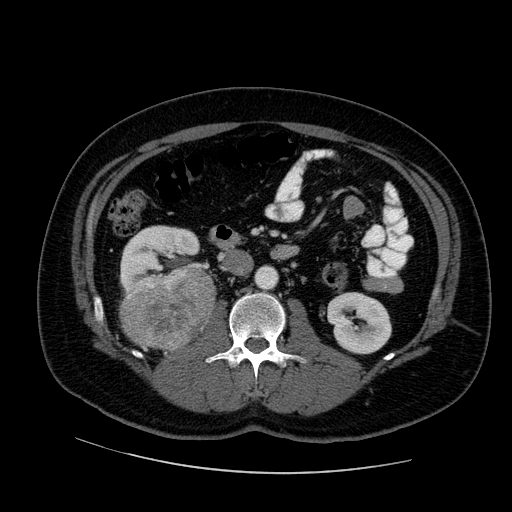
Picture 1: Axial slice of a contrast-enhanced CT, soft-tissue window (W 450, L 110). 412 mm wide.
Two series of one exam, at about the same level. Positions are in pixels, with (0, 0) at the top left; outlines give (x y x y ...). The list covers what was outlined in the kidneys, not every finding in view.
| Finding | Details | Position |
|---|---|---|
| Right kidney | 7.4 × 4.5 cm | outline (161 225 185 228 196 235 199 250 190 257 201 263 201 267 184 267 166 274 149 275 135 282 125 293 119 281 119 265 125 245 136 233 145 227) |
| Region outlined for the mass in the right kidney | – | outline (184 268 201 268 212 277 216 293 209 320 201 334 182 348 173 351 142 348 133 344 122 331 118 316 119 304 139 280) |
| Left kidney | 5.6 × 4.7 cm, mean 175 HU | outline (345 293 358 293 377 300 387 311 389 317 390 334 386 342 380 348 368 353 352 352 339 346 334 335 334 325 328 322 327 317 327 308 330 300) |
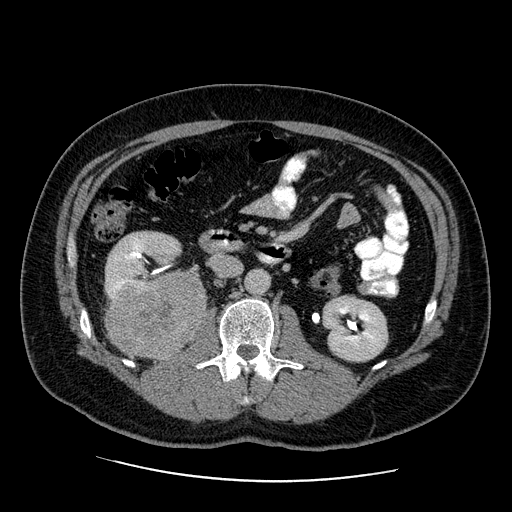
Picture 2: Axial slice of a contrast-enhanced CT (delayed phase), soft-tissue window (W 360, L 60). 397 mm wide.
| Finding | Details | Position |
|---|---|---|
| Right kidney | about 130 HU | outline (151 230 171 235 180 241 182 252 177 258 178 262 176 266 170 269 188 269 190 272 174 270 149 280 126 280 119 286 109 301 104 292 104 266 108 252 121 237 134 231) |
| Region outlined for the mass in the right kidney | – | outline (174 271 189 272 201 280 207 298 205 314 193 340 170 358 158 360 130 357 106 338 104 312 123 282 150 281) |
| Left kidney | 5.7 × 5.0 cm, averaging 135 HU | outline (343 295 353 296 373 304 381 311 386 321 388 341 374 358 364 362 352 362 338 357 330 350 327 341 329 331 322 324 322 313 324 305 332 299) |
Tissue diagnosis of the mass in the right kidney: clear cell renal cell carcinoma.